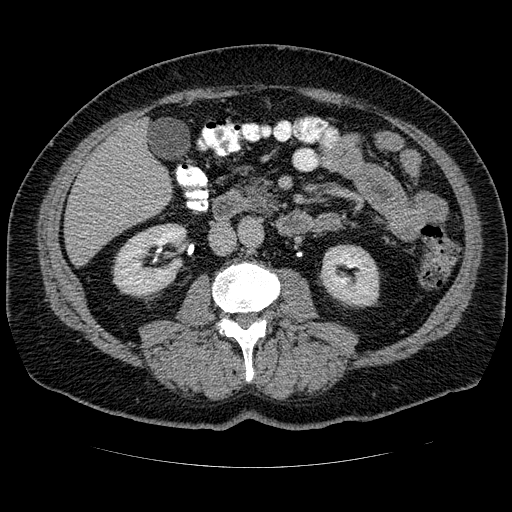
Picture 1: Delayed-phase CT, axial slice, soft-tissue window.
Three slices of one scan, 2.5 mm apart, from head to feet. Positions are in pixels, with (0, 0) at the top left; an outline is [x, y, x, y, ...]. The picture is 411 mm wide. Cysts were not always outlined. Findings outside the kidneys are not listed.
FINDINGS:
1. The picture shows the right kidney, 7.3 cm in long axis; outline [175, 223, 186, 230, 187, 247, 180, 255, 183, 262, 173, 282, 162, 290, 142, 297, 121, 293, 113, 282, 112, 268, 118, 251, 127, 239, 155, 225].
2. The left kidney is seen (6.0 × 4.6 cm); outline [348, 244, 358, 246, 370, 254, 378, 273, 379, 289, 376, 304, 345, 305, 326, 291, 321, 283, 320, 274, 322, 259, 327, 249].
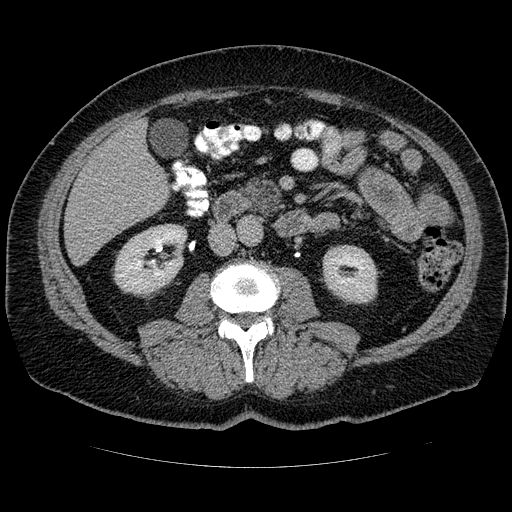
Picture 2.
FINDINGS:
1. The picture shows the right kidney, 7.3 × 4.9 cm; outline [172, 223, 185, 227, 187, 237, 182, 252, 183, 263, 173, 281, 159, 291, 147, 295, 135, 295, 121, 291, 113, 279, 113, 268, 116, 255, 122, 245, 134, 235, 151, 226].
2. Left kidney: 5.6 × 4.4 cm; outline [339, 245, 350, 245, 369, 253, 377, 272, 377, 293, 373, 302, 367, 304, 345, 303, 327, 290, 322, 278, 322, 260, 327, 249].
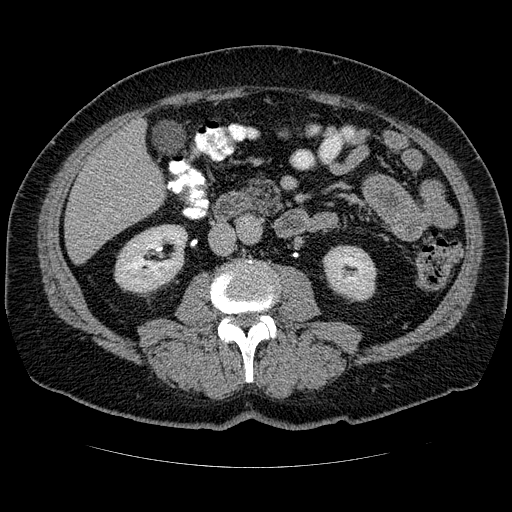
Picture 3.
FINDINGS:
1. Right kidney: 7.0 cm in long axis; outline [175, 224, 184, 227, 187, 234, 184, 262, 177, 275, 154, 291, 139, 293, 123, 291, 115, 280, 114, 270, 117, 256, 125, 243, 153, 226].
2. The picture shows the left kidney, 5.1 × 4.0 cm; outline [346, 245, 360, 248, 368, 253, 376, 269, 375, 291, 370, 298, 362, 301, 352, 301, 329, 286, 322, 261, 330, 249].